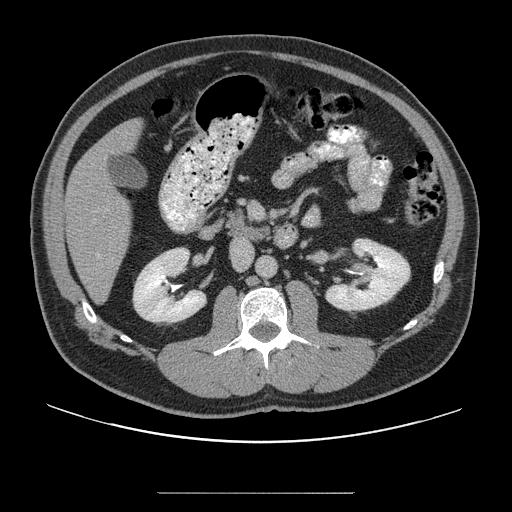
Picture 1: Contrast-enhanced CT, axial slice, soft-tissue window (W 400, L 40).
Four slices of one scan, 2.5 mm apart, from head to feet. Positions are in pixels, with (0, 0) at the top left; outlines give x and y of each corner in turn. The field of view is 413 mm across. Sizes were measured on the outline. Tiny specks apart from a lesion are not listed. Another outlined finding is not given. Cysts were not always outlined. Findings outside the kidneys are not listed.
The picture shows the right kidney, 68 mm in long axis, averaging 155 HU; <outline>185 247 190 252 187 269 168 280 184 284 175 292 176 296 201 284 206 299 205 306 184 320 171 324 157 324 142 319 134 309 132 300 134 283 146 263 166 250</outline>. The picture shows the outer part of the tumor in the left kidney, 13 × 7 mm; <outline>339 248 345 248 347 249 346 254 334 258 334 255</outline>. The picture shows the left kidney, 74 × 57 mm; <outline>357 238 367 238 389 246 406 259 410 268 409 280 390 301 364 311 345 311 332 305 325 298 325 290 334 284 333 276 342 278 343 283 350 283 356 277 342 269 350 267 352 262 362 261 351 249 353 241</outline>.
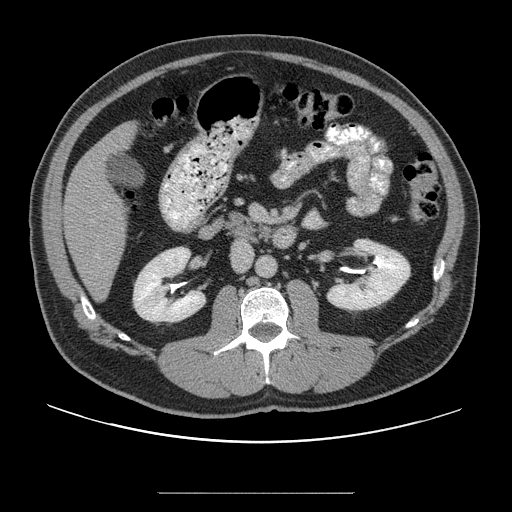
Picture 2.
The picture shows the right kidney, 68 × 59 mm, averaging 160 HU; <outline>187 247 195 268 186 268 173 278 172 282 191 280 178 288 174 295 176 298 181 297 182 290 186 293 202 285 205 305 178 322 154 323 142 319 132 302 134 283 140 271 166 249</outline>. The picture shows the left kidney, 73 × 56 mm; <outline>366 238 387 245 403 254 409 263 410 275 387 302 367 310 349 311 328 302 326 293 334 284 336 277 350 282 360 276 339 271 340 266 362 267 373 259 369 256 365 261 362 257 346 254 355 239</outline>.
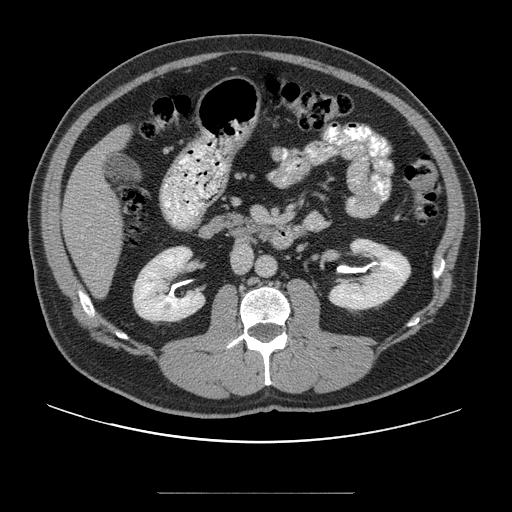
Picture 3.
The picture shows the right kidney, 69 mm in long axis, mean 160 HU; <outline>186 246 191 250 191 259 196 268 181 274 176 280 194 279 190 284 176 289 175 295 180 297 181 291 202 286 205 298 204 305 197 311 175 322 152 322 142 318 135 310 132 299 133 285 141 269 167 248</outline>. The left kidney is seen (72 × 57 mm, about 165 HU); <outline>354 239 369 239 401 252 410 265 410 274 388 300 377 307 357 311 339 307 329 301 328 294 338 277 361 274 338 274 337 271 340 264 363 266 370 260 349 254</outline>.
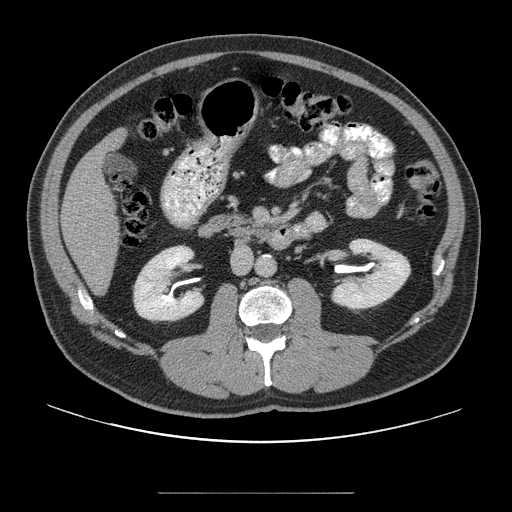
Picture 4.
The right kidney is seen (69 mm in long axis); <outline>188 246 193 252 191 261 196 263 196 268 182 273 175 279 195 276 199 281 177 287 173 294 177 298 181 292 193 286 200 287 204 299 202 306 175 321 152 321 141 317 134 307 133 287 141 268 150 259 168 247</outline>. The left kidney is seen (69 × 56 mm, mean 170 HU); <outline>359 238 369 239 402 253 409 263 410 273 402 287 391 297 376 306 360 310 351 310 332 300 331 294 337 284 334 282 335 279 346 275 337 274 341 264 362 265 368 260 360 255 346 257 352 240</outline>.